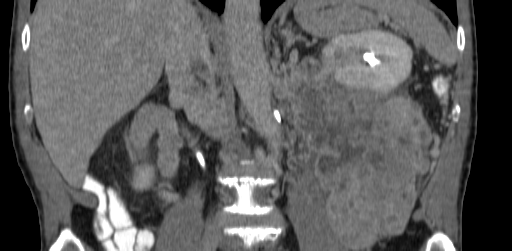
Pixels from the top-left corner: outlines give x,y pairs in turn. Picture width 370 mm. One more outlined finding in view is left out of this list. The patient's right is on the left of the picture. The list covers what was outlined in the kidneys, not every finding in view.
| Finding | Details | Position |
|---|---|---|
| Right kidney | 24 mm in long axis | outline (143,163,151,163,155,169,155,176,152,186,144,191,135,191,130,183,130,177,133,168) |
| Left kidney | 69 × 45 mm | outline (378,28,403,38,411,48,410,73,394,89,349,84,334,79,317,58,319,48,329,38,342,33) |
Contrast-enhanced CT (delayed phase), coronal reformat, soft-tissue window.